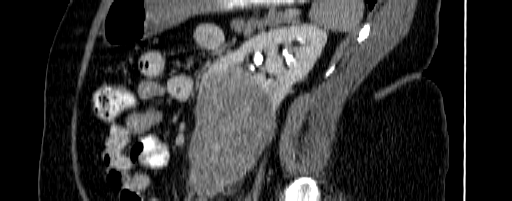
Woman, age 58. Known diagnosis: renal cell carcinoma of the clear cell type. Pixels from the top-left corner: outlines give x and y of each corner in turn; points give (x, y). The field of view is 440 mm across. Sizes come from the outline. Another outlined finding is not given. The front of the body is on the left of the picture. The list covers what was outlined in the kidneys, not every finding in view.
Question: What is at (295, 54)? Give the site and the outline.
Answer: Left kidney; <outline>294 23 310 23 325 29 327 35 321 54 303 80 293 85 278 106 263 82 242 64 210 68 217 59 259 32</outline>.
Delayed-phase CT, sagittal reformat, soft-tissue window (W 400, L 90).